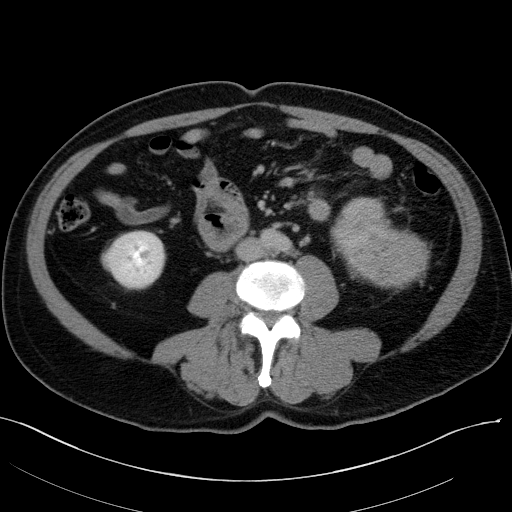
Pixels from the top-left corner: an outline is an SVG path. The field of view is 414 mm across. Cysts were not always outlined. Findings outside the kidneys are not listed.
The picture shows the right kidney, 53 × 48 mm, mean 130 HU; outline M135 230L149 231L159 237L163 244L165 262L159 278L152 285L142 289H128L122 287L103 268L100 257L115 237Z. Mass in the left kidney: 86 × 54 mm, mean 60 HU; outline M360 197L380 199L393 227L408 230L427 242L429 256L424 276L402 288L379 287L359 277L352 278L330 234L342 207L349 200Z.
Pathology of the mass in the left kidney: renal cell carcinoma of the clear cell type.
Axial slice of a contrast-enhanced CT (delayed phase), soft-tissue window (W 350, L 50).